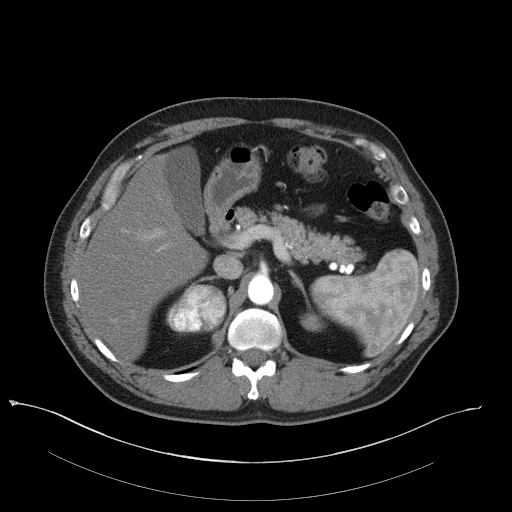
Axial slice of a contrast-enhanced CT (arterial phase), soft-tissue window.
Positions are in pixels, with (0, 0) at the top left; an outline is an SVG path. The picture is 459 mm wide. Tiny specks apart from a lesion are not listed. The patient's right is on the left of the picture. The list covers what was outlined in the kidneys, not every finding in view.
- Right kidney: outline M176 301L175 309L171 318V326L174 330H172L167 325L166 315L168 307Z
- Right renal mass: 5.5 × 4.5 cm; outline M212 285L222 292L226 302V310L222 323L215 330L181 332L172 327V318L177 300L187 286Z
- Left kidney: 2.3 cm in long axis; outline M308 312H313L319 315L324 325L320 330H308L301 325L300 317Z
The right renal mass proved to be clear cell RCC.